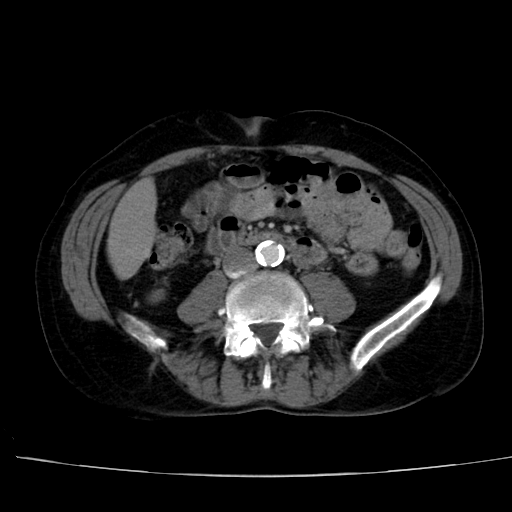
Contrast-enhanced CT, axial slice, soft-tissue window.
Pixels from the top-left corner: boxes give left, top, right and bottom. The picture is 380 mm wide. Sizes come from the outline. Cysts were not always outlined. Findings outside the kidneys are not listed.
Right kidney: 1.3 × 0.9 cm; <box>149 288 164 302</box>.